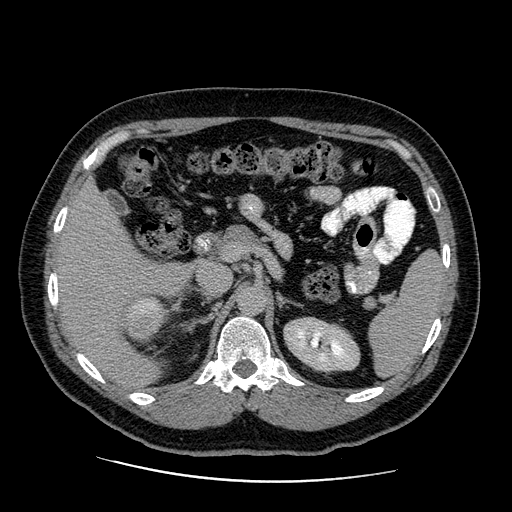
Delayed-phase CT, axial slice, soft-tissue window (W 360, L 60).
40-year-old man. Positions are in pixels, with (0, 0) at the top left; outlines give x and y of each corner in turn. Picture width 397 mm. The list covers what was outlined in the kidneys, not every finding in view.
- Edge of the region outlined for the mass in the right kidney: <outline>161 311 164 312 166 319 148 342 141 343 131 339 127 335 124 326 125 317 146 312 157 314</outline>
- Right kidney: 33 × 14 mm, about 120 HU; <outline>149 296 160 299 167 313 165 315 162 310 157 314 146 311 129 316 125 315 128 305 134 300</outline>
- Left kidney: 66 × 40 mm, averaging 125 HU; <outline>307 316 338 324 351 334 358 346 358 365 354 369 328 372 312 369 288 349 282 332 284 324</outline>